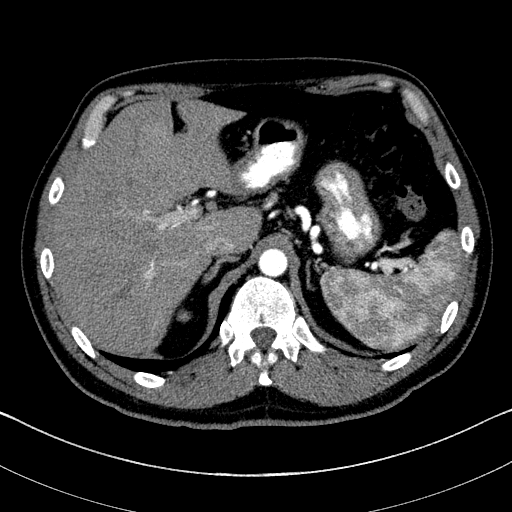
Picture 1: Arterial-phase CT, axial slice, soft-tissue window (W 300, L 70).
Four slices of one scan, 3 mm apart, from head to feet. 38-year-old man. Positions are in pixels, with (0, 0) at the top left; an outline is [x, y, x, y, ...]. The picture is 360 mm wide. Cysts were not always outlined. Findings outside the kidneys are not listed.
Right kidney: 1.0 × 1.0 cm; outline [179, 309, 189, 311, 190, 319, 185, 321, 177, 320].
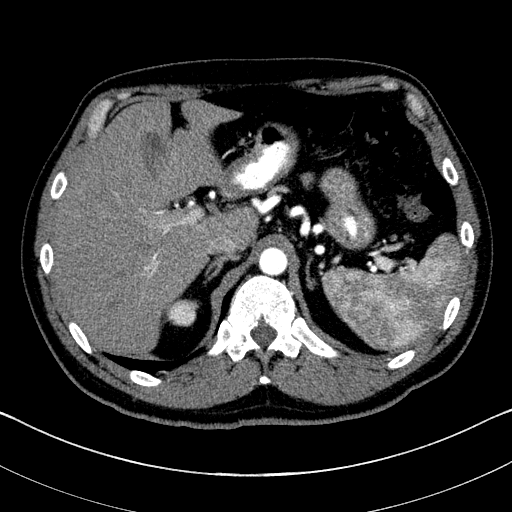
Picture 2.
The picture shows the right kidney, 2.6 × 2.0 cm; outline [183, 299, 194, 300, 198, 303, 194, 321, 190, 325, 187, 326, 173, 324, 166, 319, 166, 311, 167, 307, 178, 300].
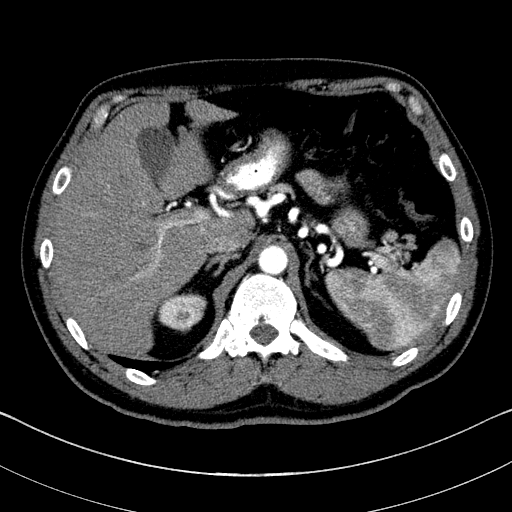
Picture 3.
The picture shows the right kidney, 3.7 × 2.7 cm; outline [183, 293, 196, 293, 204, 296, 207, 302, 204, 314, 189, 330, 178, 331, 159, 321, 159, 308, 165, 300].
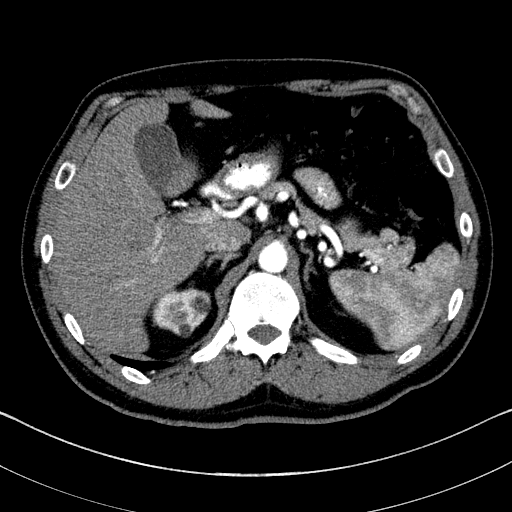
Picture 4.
Right kidney: 4.5 cm in long axis; outline [193, 288, 209, 294, 210, 304, 200, 294, 190, 302, 199, 313, 207, 313, 191, 333, 190, 325, 187, 322, 179, 324, 178, 335, 152, 322, 152, 308, 167, 292].